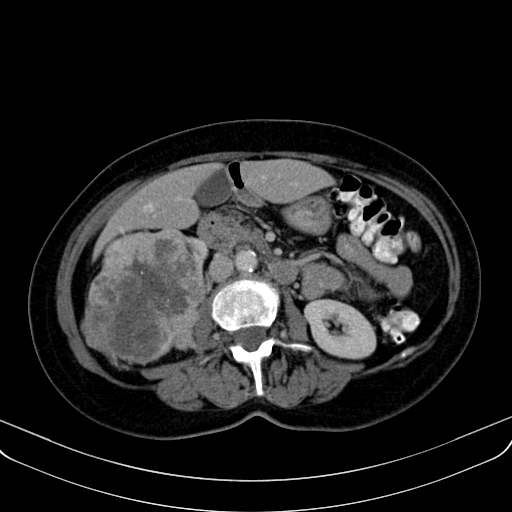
Picture 1: Axial slice of a contrast-enhanced CT (venous phase), soft-tissue window (W 400, L 90).
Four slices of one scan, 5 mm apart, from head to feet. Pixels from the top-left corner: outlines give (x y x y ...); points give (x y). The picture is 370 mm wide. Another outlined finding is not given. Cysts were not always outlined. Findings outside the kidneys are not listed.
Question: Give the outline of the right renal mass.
Answer: Outline (174 229 206 247 202 277 207 293 197 307 198 318 192 328 191 347 185 349 172 347 157 359 143 364 109 357 87 345 81 325 89 286 102 269 104 252 109 243 132 233), 112 × 95 mm, mean 65 HU.
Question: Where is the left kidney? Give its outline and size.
Answer: Outline (330 299 347 304 360 311 374 329 376 344 374 350 362 358 348 358 333 355 322 349 314 340 304 316 306 305 313 301), 59 × 38 mm, about 145 HU.
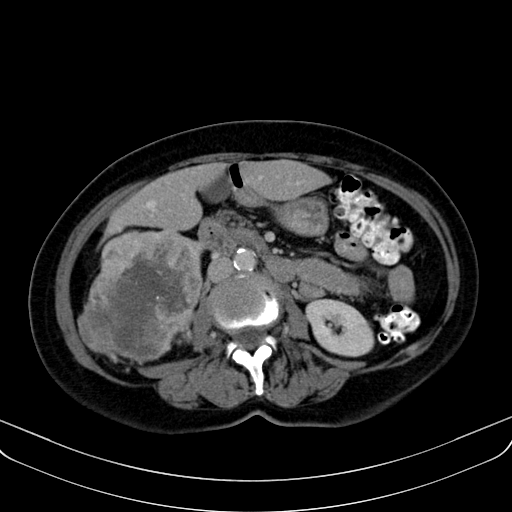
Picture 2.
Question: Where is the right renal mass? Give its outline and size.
Answer: Outline (131 230 171 230 197 243 201 250 201 288 192 312 188 337 184 332 177 334 167 352 156 359 141 363 119 355 110 357 88 349 80 336 77 321 91 284 101 271 104 245), 110 mm in long axis, about 70 HU.
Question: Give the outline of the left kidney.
Answer: Outline (330 299 352 306 372 330 374 341 371 350 358 356 348 356 323 348 315 338 306 317 307 305 315 300), 57 × 37 mm, averaging 150 HU.
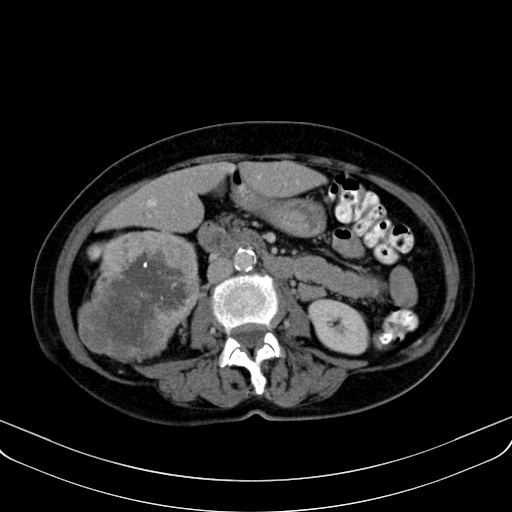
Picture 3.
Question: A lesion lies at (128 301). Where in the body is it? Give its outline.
Answer: Right renal mass, 107 mm in long axis, about 65 HU; outline (153 230 181 237 192 244 194 248 199 281 198 295 185 321 176 326 165 349 157 355 141 360 122 361 87 349 79 336 78 312 80 306 90 297 95 281 100 275 102 259 107 243 122 233).
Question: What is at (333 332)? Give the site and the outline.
Answer: Left kidney, 52 × 34 mm, mean 150 HU; outline (328 299 344 303 357 311 368 334 366 348 360 353 353 354 336 351 325 346 319 338 309 317 308 308 310 303).
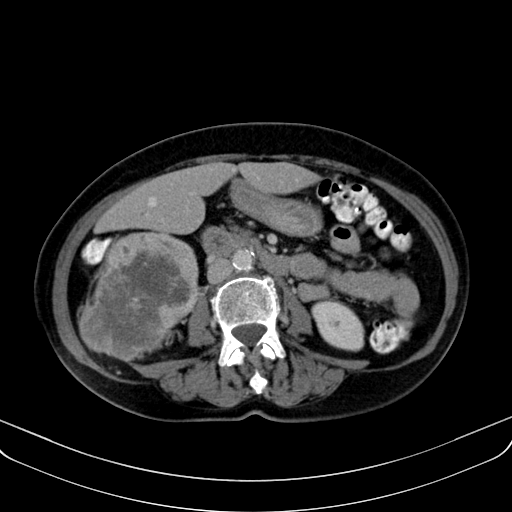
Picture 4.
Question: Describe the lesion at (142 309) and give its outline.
Answer: Right renal mass, 105 × 75 mm, averaging 70 HU; outline (132 232 165 233 185 242 194 252 198 273 197 294 193 307 173 326 162 347 155 351 126 361 89 351 79 331 80 308 93 291 108 249 118 239).
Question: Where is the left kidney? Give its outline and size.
Answer: Outline (331 301 352 309 363 328 362 348 353 351 340 349 327 343 312 316 312 305 319 302), 47 mm in long axis, averaging 160 HU.
Pathology of the right renal mass: clear cell RCC.